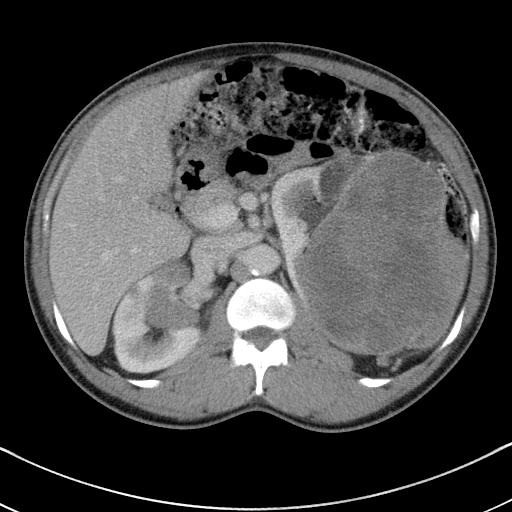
Picture 1: Contrast-enhanced CT (venous phase), axial slice, soft-tissue window (W 350, L 50).
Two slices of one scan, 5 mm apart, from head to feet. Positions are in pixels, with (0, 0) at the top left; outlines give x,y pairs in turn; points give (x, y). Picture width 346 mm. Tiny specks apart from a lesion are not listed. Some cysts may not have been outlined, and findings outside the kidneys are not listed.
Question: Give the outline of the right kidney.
Answer: Outline (151,274,152,283,144,300,144,318,158,328,153,330,154,337,161,335,161,330,175,331,191,323,195,319,194,308,199,315,200,339,182,359,163,369,147,373,131,372,123,369,115,355,113,318,124,294,128,292,137,294,135,283), mean 110 HU.
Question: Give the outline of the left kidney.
Answer: Outline (322,165,319,190,327,210,312,230,297,265,297,283,300,291,297,293,286,271,282,243,271,208,271,192,275,181,282,175,297,169).
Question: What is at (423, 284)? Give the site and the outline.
Answer: Left renal mass, 14.3 × 11.5 cm, averaging 35 HU; outline (388,149,400,149,423,162,431,162,442,175,446,195,444,220,449,231,455,238,462,241,467,251,466,280,460,299,443,333,430,347,425,349,406,349,392,354,357,354,337,346,316,330,298,295,301,291,298,283,298,265,312,230,328,210,320,189,323,165,340,156,364,156).
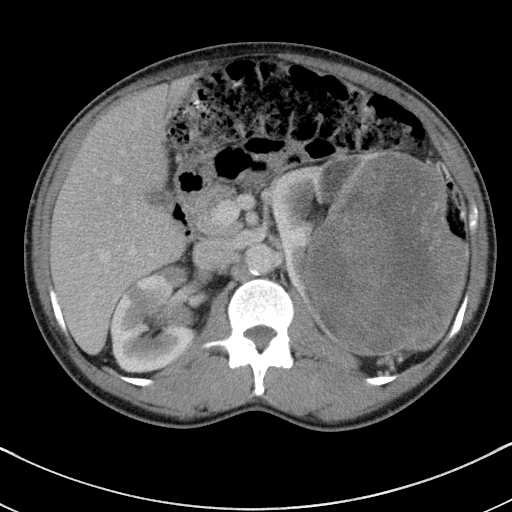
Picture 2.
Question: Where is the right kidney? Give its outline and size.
Answer: Outline (158,273,165,284,175,287,175,290,187,302,189,309,180,300,173,299,156,306,151,314,155,319,167,323,180,323,191,317,190,326,194,337,177,359,160,369,146,372,128,372,122,370,116,362,112,351,112,317,124,292,130,300,134,299,141,290,134,283,144,277), 7.0 × 5.7 cm.
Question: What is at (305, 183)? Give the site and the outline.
Answer: Left kidney; outline (324,165,319,183,322,195,327,203,318,204,314,200,312,208,315,212,322,210,324,217,310,235,301,264,300,278,305,301,286,271,282,243,272,213,272,188,274,181,287,172,305,166).
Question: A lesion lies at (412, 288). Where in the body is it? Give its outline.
Answer: Left renal mass, 14.4 cm in long axis, mean 35 HU; outline (387,150,404,152,419,161,435,165,442,174,446,190,445,219,448,230,463,240,467,248,465,282,449,317,444,333,431,347,425,350,405,351,395,355,359,355,332,341,322,331,306,302,301,278,302,263,311,235,330,207,322,195,320,182,325,164,344,156).
The left renal mass proved to be papillary RCC.